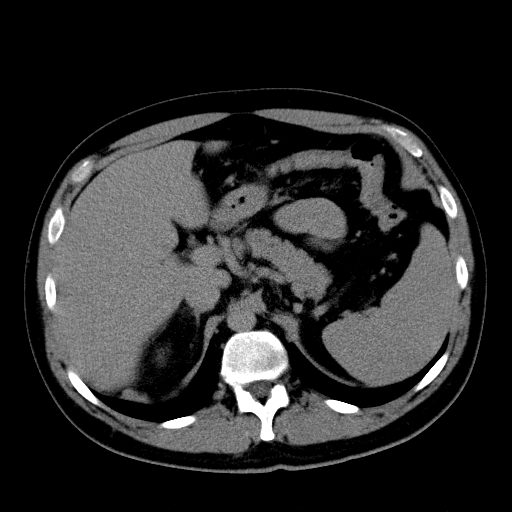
Picture 1: Delayed-phase CT, axial slice, soft-tissue window (W 300, L 70).
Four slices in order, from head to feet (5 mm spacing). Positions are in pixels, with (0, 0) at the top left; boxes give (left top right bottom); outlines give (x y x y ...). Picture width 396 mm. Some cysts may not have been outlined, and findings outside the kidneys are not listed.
FINDINGS: Right kidney: 6 mm in long axis; box (158 353 163 360).
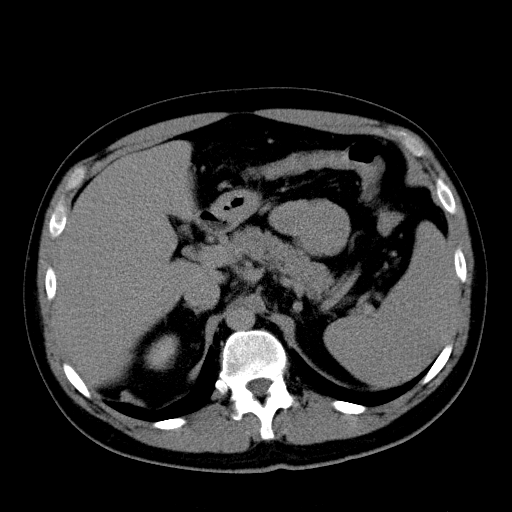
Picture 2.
FINDINGS: The right kidney is seen (34 × 24 mm); outline (163 335 176 335 178 339 177 352 171 367 163 369 146 367 144 356 151 342).
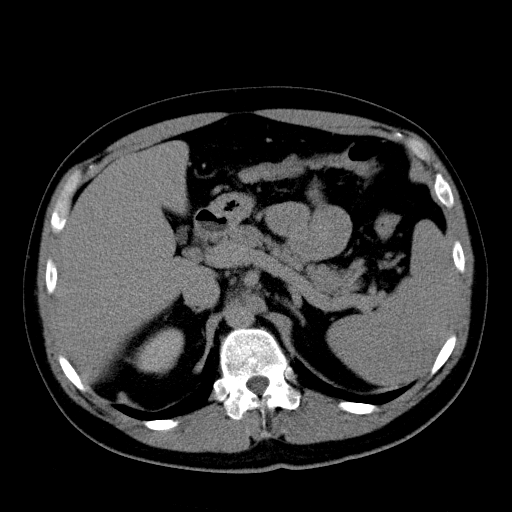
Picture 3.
FINDINGS: Right kidney: 45 × 30 mm; outline (166 327 175 328 182 332 182 351 173 367 160 374 145 372 135 366 133 362 135 354 148 336).
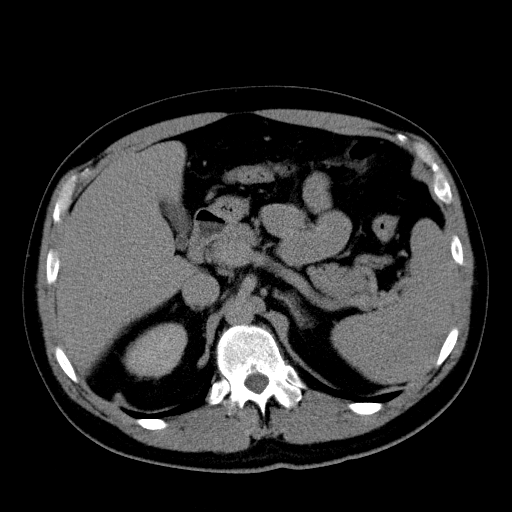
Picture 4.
FINDINGS: The right kidney is seen (55 × 37 mm); outline (170 322 183 326 187 341 179 362 171 372 156 378 140 377 126 368 123 359 127 348 146 330).